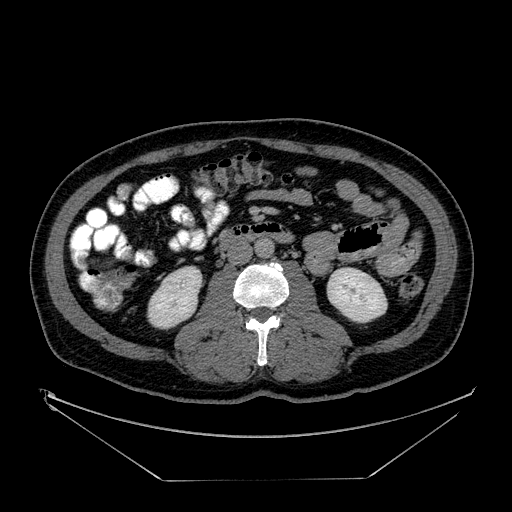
Contrast-enhanced CT, axial slice, soft-tissue window (W 400, L 90).
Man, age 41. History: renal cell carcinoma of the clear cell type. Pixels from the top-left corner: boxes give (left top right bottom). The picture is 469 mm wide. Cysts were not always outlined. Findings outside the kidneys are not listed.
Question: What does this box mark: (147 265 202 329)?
Answer: Right kidney, 6.9 cm in long axis, averaging 170 HU.
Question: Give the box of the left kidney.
Answer: Box (326 267 387 323), 6.2 × 4.5 cm, mean 180 HU.